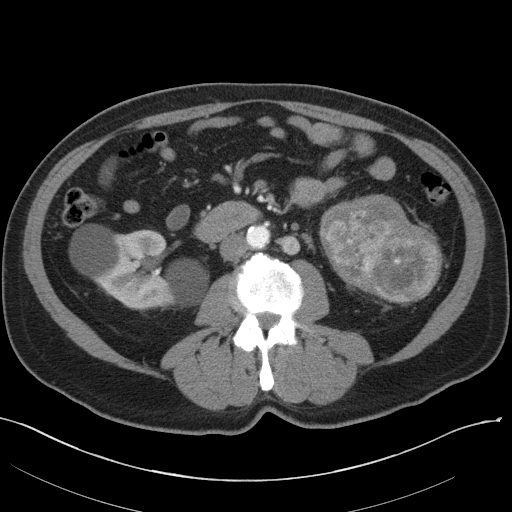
Picture 1: Contrast-enhanced CT, axial slice, soft-tissue window (W 400, L 40).
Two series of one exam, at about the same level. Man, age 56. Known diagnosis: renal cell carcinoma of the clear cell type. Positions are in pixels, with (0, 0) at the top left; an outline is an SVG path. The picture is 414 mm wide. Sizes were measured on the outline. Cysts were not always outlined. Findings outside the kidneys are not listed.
FINDINGS:
1. Right renal cyst (no. 1): 4.5 × 4.1 cm, about 0 HU; outline M87 224H96L108 229L115 234L120 249L117 265L108 273L95 278L81 273L71 262L70 254L74 233Z.
2. Right kidney: 7.4 × 6.5 cm; outline M145 229L159 233L165 240L166 253L159 262V275L164 276L173 304L141 310L123 305L94 280L108 273L119 261L121 248L115 234Z.
3. A right renal cyst (no. 2) is seen (3.9 × 3.5 cm, averaging 0 HU); outline M188 259L197 261L206 271L208 276L207 289L204 298L198 304L182 306L173 302L168 291L165 275L172 263L178 260Z.
4. A mass in the left kidney is seen (10.7 × 7.9 cm, averaging 50 HU); outline M382 194L394 199L410 223L422 226L436 237L441 252V268L428 295L402 303L386 300L359 287H348L334 270L323 247L319 232L323 213L342 201Z.
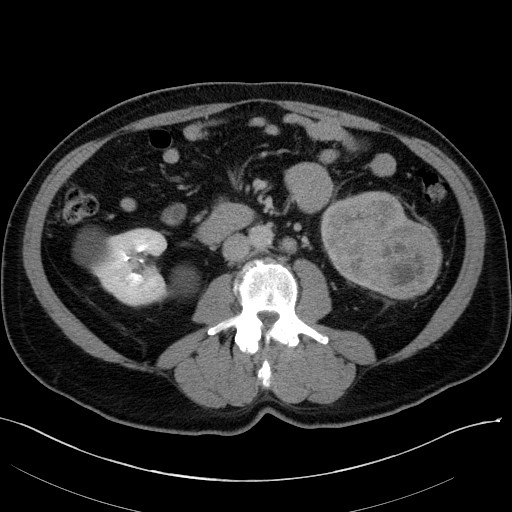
Picture 2: Axial slice of a delayed-phase CT, soft-tissue window (W 350, L 50).
FINDINGS:
1. A right renal cyst (no. 1) is seen (3.6 × 3.2 cm, about 5 HU); outline M86 227H96L108 235L111 248L110 261L92 271L77 262L73 254L77 236Z.
2. Right kidney: 7.0 × 6.5 cm; outline M146 227L159 231L166 240V248L155 262L170 295L159 302L136 307L116 299L101 287L91 272L111 260L109 236Z.
3. The picture shows the edge of the right renal cyst (no. 2), 2.9 cm in long axis; outline M179 266H186L193 268L198 276V289L195 292L186 296L180 294L175 296H171L168 287L172 283L171 278L173 270Z.
4. A mass in the left kidney is seen (10.6 × 7.9 cm, about 55 HU); outline M364 192H385L399 199L408 218L433 227L441 250L439 273L430 287L414 298L396 299L347 281L330 261L321 237V218L330 203Z.
Mean attenuation of the mass in the left kidney: 50 HU on picture 1 and 55 HU on picture 2 (delayed phase).